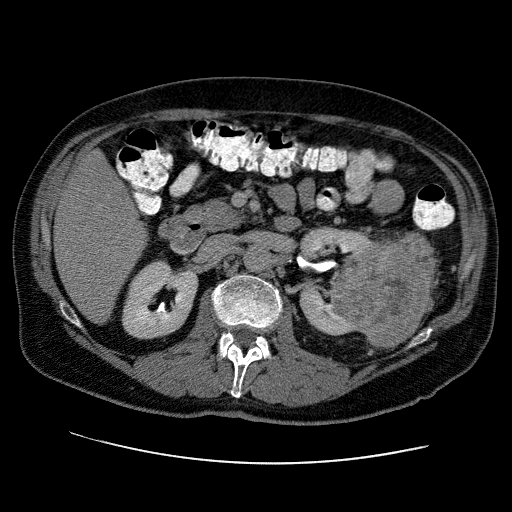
Contrast-enhanced CT (delayed phase), axial slice, soft-tissue window (W 450, L 110).
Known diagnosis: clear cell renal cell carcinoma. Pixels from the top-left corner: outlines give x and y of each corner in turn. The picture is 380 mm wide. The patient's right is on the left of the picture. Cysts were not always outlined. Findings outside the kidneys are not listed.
The picture shows the right kidney, 6.7 × 5.1 cm, averaging 165 HU; <outline>163 261 174 271 190 271 195 274 197 287 192 305 178 329 150 339 133 337 125 331 122 323 123 308 129 285 139 270 153 262</outline>. Left kidney: averaging 160 HU; <outline>323 226 358 231 368 240 368 244 343 261 345 256 338 248 334 253 318 258 320 261 332 259 342 265 330 285 330 303 333 312 354 330 336 335 311 326 299 302 301 283 305 277 321 278 322 281 319 284 329 288 328 281 333 270 306 273 300 252 303 235 311 229</outline>. The picture shows a tumor in the left kidney, 9.2 × 7.5 cm, about 90 HU; <outline>406 231 421 233 434 248 438 261 430 290 433 306 424 314 419 326 406 341 391 349 374 347 367 341 364 334 355 330 333 312 331 286 334 276 345 258 368 244 368 237 375 240</outline>.